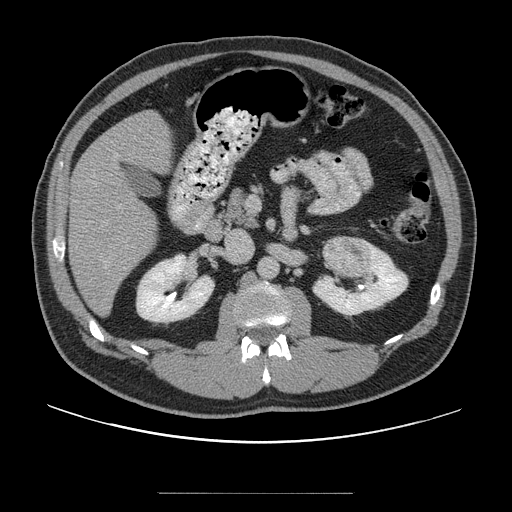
Picture 1: Contrast-enhanced CT, axial slice, soft-tissue window (W 400, L 40).
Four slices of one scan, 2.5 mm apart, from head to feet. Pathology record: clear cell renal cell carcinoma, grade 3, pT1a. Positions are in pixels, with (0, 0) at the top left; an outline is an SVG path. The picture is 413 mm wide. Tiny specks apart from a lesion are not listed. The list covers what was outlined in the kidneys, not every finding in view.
- Right kidney: 68 × 51 mm; outline M178 253L197 263L198 275L206 274L214 281L213 291L205 304L187 318L167 324L153 323L140 317L136 310L137 286L144 273L156 262Z
- Left renal mass: 44 × 36 mm; outline M336 236L364 239L370 246L372 255L370 272L363 277L354 279L341 277L325 268L323 255L325 242Z
- Left kidney: outline M368 242L388 253L408 278L407 286L400 296L375 310L350 316L333 311L312 290L314 282L324 274L338 275L340 283L346 288L354 287V280L363 277L371 271L373 255Z
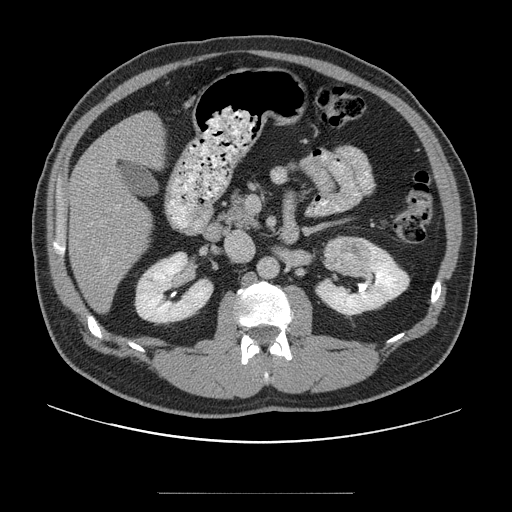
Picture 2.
- Right kidney: 66 mm in long axis; outline M179 251L186 253L197 266L195 277L177 288L174 299H178L200 278L207 277L213 285L205 306L182 320L156 324L140 318L136 311V286L141 275L157 260Z
- Left renal mass: 42 mm in long axis; outline M338 236L363 238L369 245L372 255L370 270L362 277H353L326 268L324 250L328 240Z
- Left kidney: outline M365 239L389 252L407 272L409 283L402 294L380 308L345 315L328 307L316 295L315 286L335 272L337 279L334 284L356 291V283L363 281L362 278L370 271L372 250Z
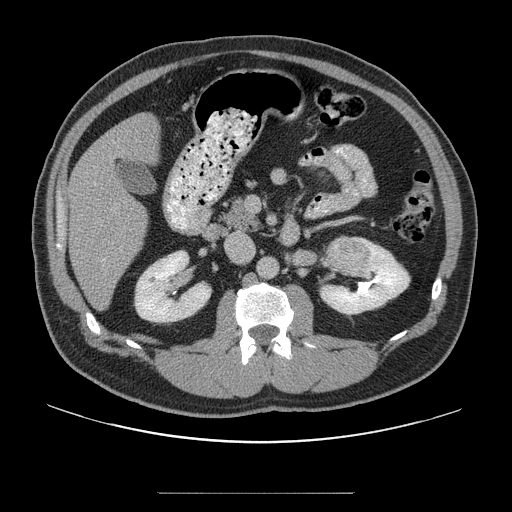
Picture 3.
- Right kidney: 65 × 56 mm; outline M178 250H184L189 256L190 265H194L195 267L191 280L179 287L176 297L194 283L204 280L212 290L205 305L189 317L167 324H158L141 318L134 305L135 287L140 275L157 259Z
- Left renal mass: 40 × 33 mm; outline M342 235L363 239L371 252L369 270L362 276H351L330 270L325 265V249L327 245Z
- Left kidney: outline M361 237L389 250L408 272L410 280L403 292L383 306L346 315L327 306L320 297L318 287L325 274L331 271L336 272V277L329 283L348 286L352 291L356 289V282L362 280L360 277L369 271L372 259L371 249Z
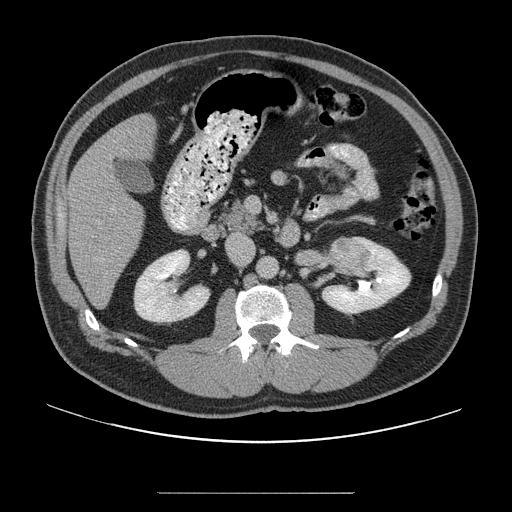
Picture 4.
- Right kidney: 66 × 57 mm; outline M178 249L186 250L190 256L189 270L180 277L183 282L180 285L177 293L179 294L192 285L202 282L210 294L205 305L189 317L168 324H159L141 318L134 308L133 299L135 285L140 274L155 259Z
- Left kidney (part 1 of 2): outline M334 270L337 272L335 277L324 282L325 274Z
- Left kidney (part 2 of 2): outline M356 237H364L390 249L408 268L411 278L403 292L383 305L347 314L327 305L322 291L327 285L349 283L352 288H356V276L367 270L372 257L369 248Z
- Left renal mass: 37 × 31 mm; outline M339 237L358 238L369 248L371 257L367 269L363 274L346 275L335 271L332 265L327 262L326 254L331 243Z